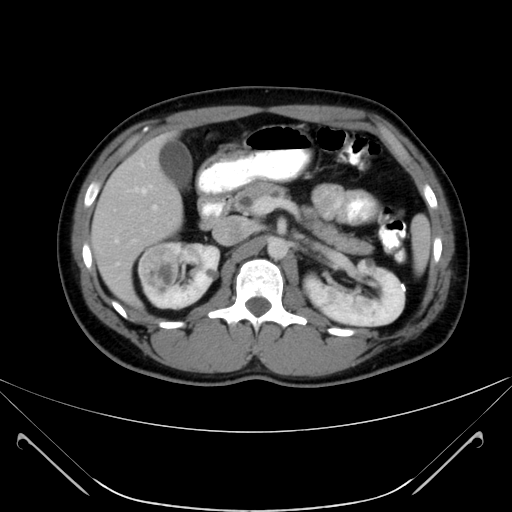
Venous-phase CT, axial slice, soft-tissue window (W 360, L 60).
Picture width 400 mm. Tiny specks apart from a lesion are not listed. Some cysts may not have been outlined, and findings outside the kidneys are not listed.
- Mass in the upper pole of the right kidney: 3.6 × 3.4 cm, mean 95 HU
- Right kidney
- Right renal cyst: 1.2 × 0.8 cm
- Left kidney: 8.3 × 5.3 cm
- Cyst in the middle part of the left kidney: 0.8 × 0.7 cm
The mass in the upper pole of the right kidney proved to be clear cell renal cell carcinoma.